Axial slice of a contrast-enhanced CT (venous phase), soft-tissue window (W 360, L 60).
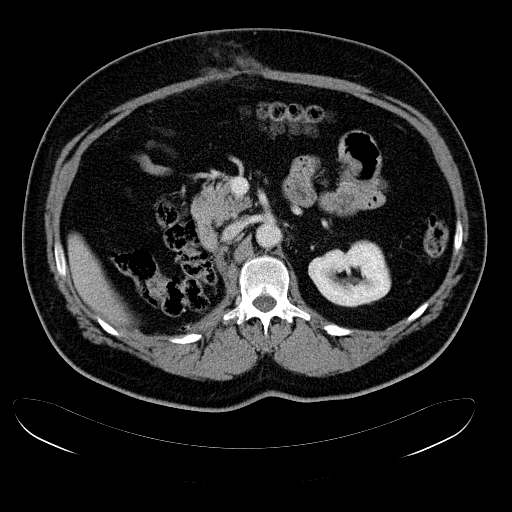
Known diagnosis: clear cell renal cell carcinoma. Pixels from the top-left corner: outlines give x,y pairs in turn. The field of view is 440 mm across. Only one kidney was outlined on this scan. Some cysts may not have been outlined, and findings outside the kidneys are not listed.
FINDINGS: The picture shows the left kidney, 7.4 cm in long axis; outline (361,240,378,245,387,264,391,283,385,296,372,302,353,306,335,304,319,292,308,274,308,265,312,258,327,251,338,249,346,252,351,244).